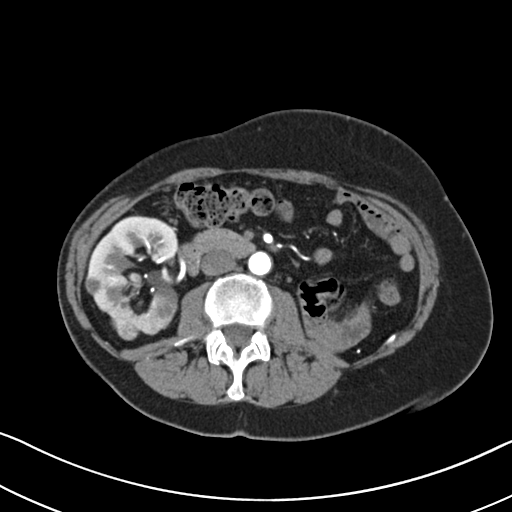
Picture 1: Contrast-enhanced CT (arterial phase), axial slice, soft-tissue window.
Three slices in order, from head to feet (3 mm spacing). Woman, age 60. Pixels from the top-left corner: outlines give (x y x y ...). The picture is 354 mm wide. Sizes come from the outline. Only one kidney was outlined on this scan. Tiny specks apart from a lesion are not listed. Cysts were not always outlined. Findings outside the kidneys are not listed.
The picture shows the right kidney, 87 mm in long axis; outline (130 216 156 218 175 229 178 244 171 265 165 265 170 275 170 286 159 288 153 297 152 308 157 318 173 317 166 328 156 333 139 332 131 340 127 340 117 333 110 316 94 302 91 294 100 290 101 281 94 277 86 279 89 261 96 244 119 220). Outer part of the mass in the right kidney: 23 mm in long axis; outline (162 287 170 287 175 292 177 299 176 308 174 314 166 318 160 318 157 317 154 314 152 308 154 297 159 288).
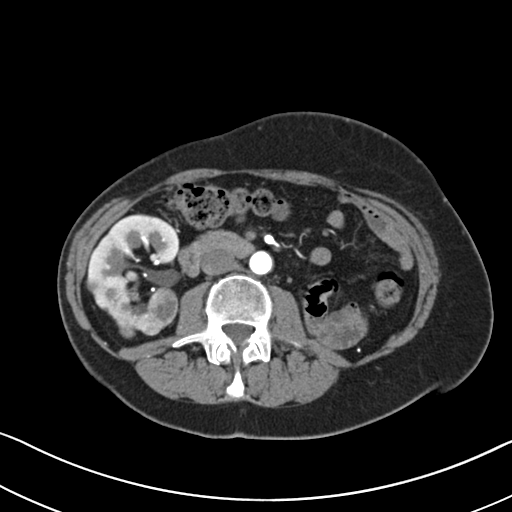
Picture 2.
The right kidney is seen (86 × 60 mm); outline (141 214 170 223 177 233 178 251 173 263 154 265 150 258 150 253 154 251 153 247 148 251 142 245 133 249 134 254 140 260 137 263 131 258 128 260 133 266 130 269 138 275 139 300 130 304 146 304 151 296 150 288 158 286 142 277 142 268 171 270 173 275 169 289 160 289 151 297 148 310 159 322 166 323 174 318 153 335 138 330 128 337 120 334 111 316 95 304 91 292 98 284 87 283 87 274 93 249 114 223 127 216). The edge of the mass in the right kidney is seen (24 × 20 mm); outline (166 288 174 292 176 296 177 309 174 318 164 322 155 319 150 315 149 304 151 297 157 291).
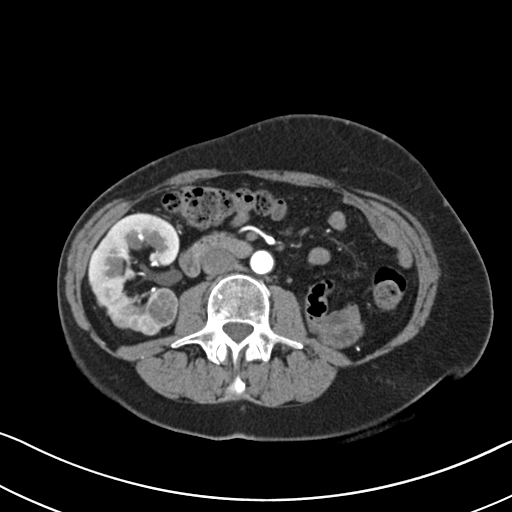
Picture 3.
The right kidney is seen (86 × 62 mm); outline (136 213 155 215 167 220 174 226 179 241 176 258 173 263 165 266 150 265 149 257 154 250 151 246 132 248 129 252 133 259 136 260 136 263 132 262 130 266 136 271 141 270 142 266 151 273 162 273 172 269 174 270 173 281 167 287 160 288 146 302 147 314 155 322 166 324 173 321 151 335 117 327 107 315 104 308 96 302 88 279 89 261 95 246 117 220). The outer part of the mass in the right kidney is seen (26 × 22 mm); outline (161 288 168 288 174 292 177 299 177 310 175 318 166 323 156 322 147 314 146 309 147 302 151 295).